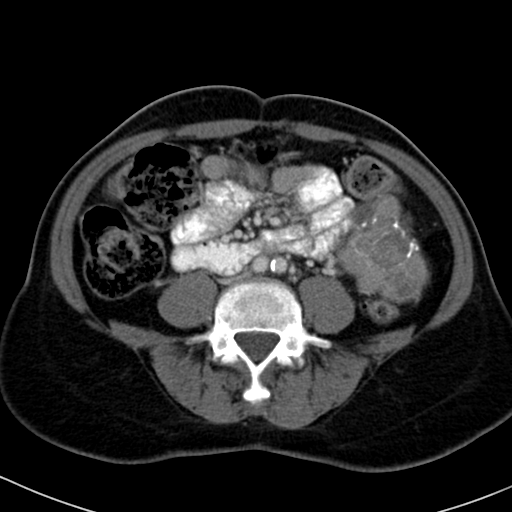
Picture 1: Contrast-enhanced CT (venous phase), axial slice, soft-tissue window (W 450, L 110).
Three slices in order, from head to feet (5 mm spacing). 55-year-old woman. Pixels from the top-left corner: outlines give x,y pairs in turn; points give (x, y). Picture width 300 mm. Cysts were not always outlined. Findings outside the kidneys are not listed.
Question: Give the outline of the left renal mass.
Answer: Outline (388,198,397,202,402,215,410,219,411,236,420,248,429,273,428,282,417,300,396,302,379,293,362,292,358,289,355,278,340,264,338,251,355,225,354,214,358,206), 65 × 49 mm, averaging 85 HU.
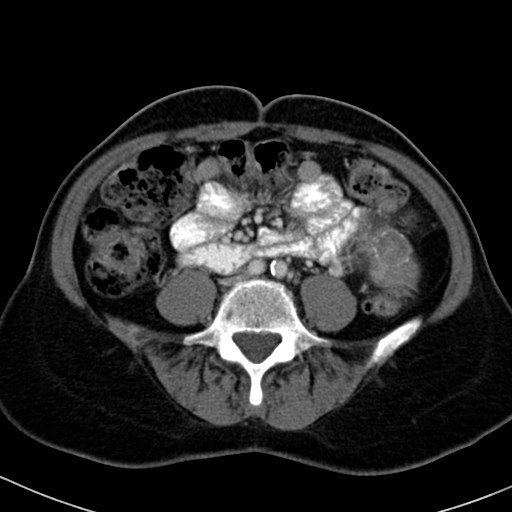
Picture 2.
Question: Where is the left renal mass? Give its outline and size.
Answer: Outline (381,212,388,215,394,227,405,235,419,264,420,274,416,288,405,296,398,295,392,289,377,286,357,263,354,247,358,234), 52 × 33 mm, mean 75 HU.
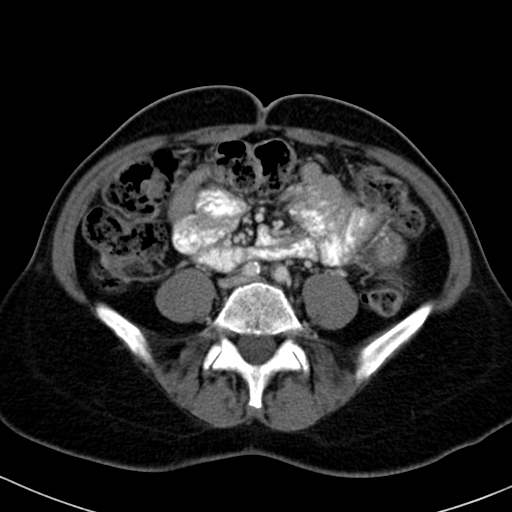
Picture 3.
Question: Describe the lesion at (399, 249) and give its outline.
Answer: Outer part of the left renal mass, 22 mm in long axis; outline (384,232,391,232,398,235,406,246,405,256,398,265,390,269,386,269,380,264,372,248,376,237).
The left renal mass proved to be papillary renal cell carcinoma.